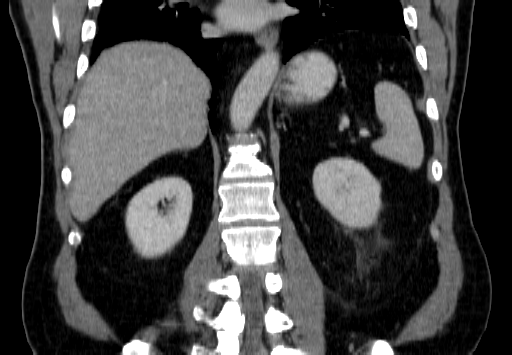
Coronal reformat of a venous-phase CT, soft-tissue window (W 400, L 90).
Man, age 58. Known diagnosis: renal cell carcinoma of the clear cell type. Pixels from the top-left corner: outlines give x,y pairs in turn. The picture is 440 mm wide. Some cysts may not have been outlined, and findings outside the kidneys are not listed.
| Finding | Details | Position |
|---|---|---|
| Right kidney | 78 × 56 mm, about 150 HU | outline (177,175,187,181,192,192,188,225,181,241,169,252,156,258,142,258,134,252,127,235,125,213,128,201,156,178) |
| Left kidney | 71 × 51 mm, averaging 140 HU | outline (330,157,352,157,363,163,379,180,382,208,373,226,365,229,351,229,343,226,323,208,312,187,312,175,318,163) |